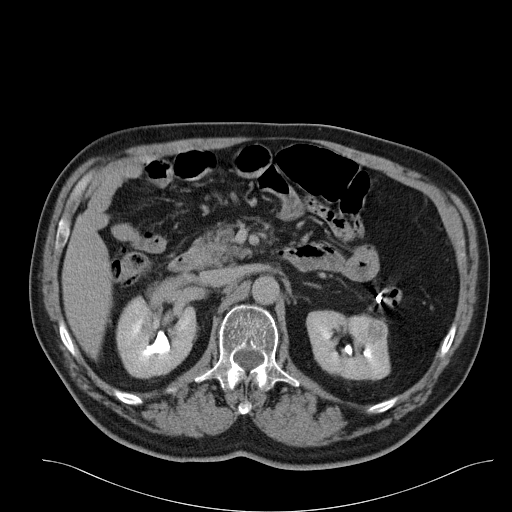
TECHNIQUE: Contrast-enhanced CT (delayed phase), axial slice, soft-tissue window.
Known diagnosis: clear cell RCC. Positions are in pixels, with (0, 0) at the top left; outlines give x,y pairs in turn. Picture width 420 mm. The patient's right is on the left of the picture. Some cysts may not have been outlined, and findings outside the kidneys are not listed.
FINDINGS:
1. Right kidney: 7.9 × 6.5 cm; outline (159,285,168,292,182,296,194,308,197,324,196,337,186,358,171,371,149,378,137,378,131,376,123,366,117,348,115,331,125,304,138,295,147,300,145,294,147,290).
2. The left kidney is seen (8.3 × 5.9 cm); outline (319,310,331,310,348,316,366,314,381,319,388,330,389,374,373,380,349,379,326,372,315,360,305,323,307,314).